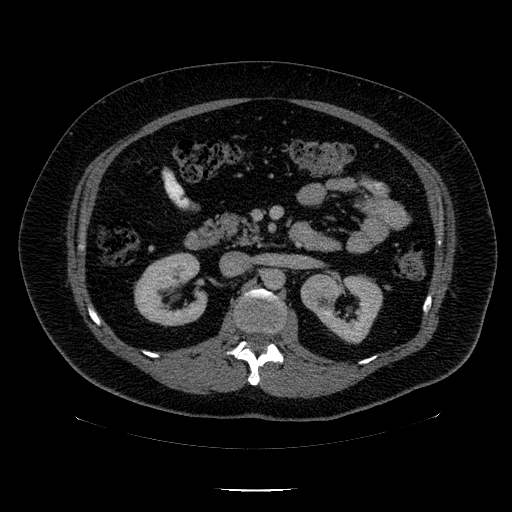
Picture 1: Contrast-enhanced CT, axial slice, soft-tissue window (W 450, L 110).
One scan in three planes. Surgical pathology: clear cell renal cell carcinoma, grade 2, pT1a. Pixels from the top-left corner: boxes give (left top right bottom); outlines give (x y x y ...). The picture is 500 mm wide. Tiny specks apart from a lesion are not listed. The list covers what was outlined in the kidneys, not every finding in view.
The right kidney (part 1 of 2) is seen (78 × 71 mm); outline (172 254 191 254 199 263 198 273 183 285 164 291 161 301 168 303 173 309 180 308 184 301 189 303 194 300 194 282 200 280 200 289 207 296 203 313 197 319 176 326 164 326 145 318 135 305 135 284 146 268 154 261). Right kidney (part 2 of 2): 10 mm in long axis; box (171 295 179 301). A mass in the upper pole of the left kidney is seen (40 mm in long axis); outline (316 274 325 274 332 278 339 285 339 296 330 309 311 309 305 306 300 296 300 290 308 277). The left kidney is seen; outline (362 275 372 280 382 292 382 305 369 332 358 343 346 342 323 325 311 310 330 310 334 304 341 318 346 307 351 306 354 311 357 307 356 298 346 290 345 296 340 295 339 286 330 276 339 276 341 280 348 276).
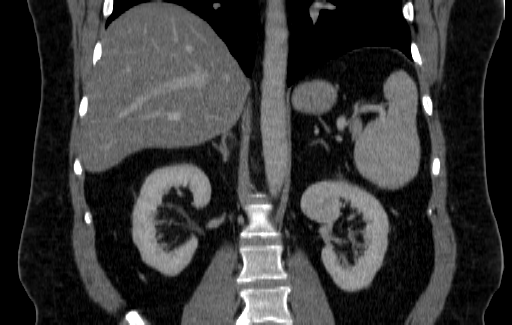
Picture 2: Contrast-enhanced CT, coronal reformat, soft-tissue window (W 450, L 110).
The right kidney is seen; outline (171 164 194 164 201 169 210 182 210 199 205 206 198 209 191 203 193 194 186 186 181 187 180 193 172 187 170 191 164 195 163 206 158 207 156 215 160 222 156 227 160 236 159 242 166 243 170 249 193 235 197 242 190 263 177 275 164 275 147 265 132 239 131 216 143 182 154 169). The picture shows a mass in the upper pole of the left kidney, 43 × 33 mm; outline (311 187 318 187 319 189 328 190 336 197 339 203 339 217 328 222 317 222 310 219 303 214 300 206 300 200 303 192). The left kidney is seen; outline (325 179 340 179 361 187 382 205 388 221 388 242 382 265 367 288 357 291 344 291 339 288 321 259 322 248 330 236 329 228 321 223 335 221 332 234 345 241 339 245 335 242 333 244 336 250 345 254 347 260 351 263 354 262 354 249 347 237 348 228 355 230 357 242 362 243 363 235 358 231 362 229 366 223 360 214 353 219 346 219 354 210 348 204 340 209 336 197 328 190 317 186 307 188 311 184).
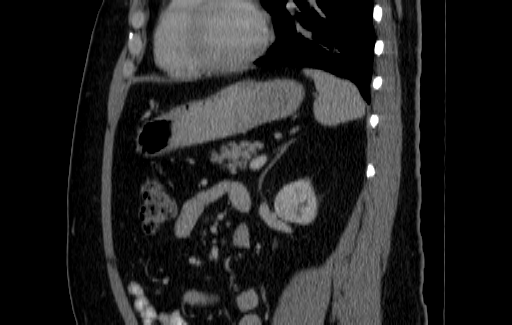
Picture 3: Contrast-enhanced CT, sagittal reformat, soft-tissue window.
Mass in the upper pole of the left kidney: 38 × 34 mm; outline (290 187 298 187 304 190 309 195 309 209 300 219 294 222 287 222 283 219 280 219 276 214 274 208 274 200 276 194 280 190 289 189). Left kidney: outline (306 177 310 180 317 197 316 216 309 224 298 224 297 220 310 209 309 195 299 186 282 187 289 182).
In three dimensions the mass in the upper pole of the left kidney is 40 × 35 × 35 mm (long axis, short axis, height), with a volume near 26 mL.